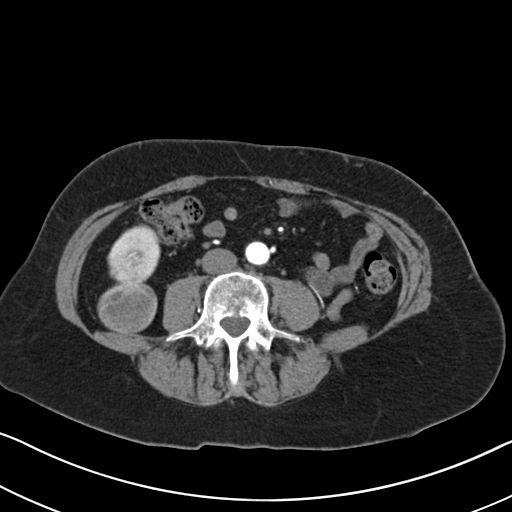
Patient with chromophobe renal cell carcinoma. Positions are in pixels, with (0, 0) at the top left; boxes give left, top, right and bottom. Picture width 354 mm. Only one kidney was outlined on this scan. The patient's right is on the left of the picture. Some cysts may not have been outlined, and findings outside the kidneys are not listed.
FINDINGS:
1. Right renal mass: 42 × 37 mm; <box>98 279 156 334</box>.
2. The right kidney is seen (46 mm in long axis); <box>107 224 159 283</box>.
Axial slice of a contrast-enhanced CT (arterial phase), soft-tissue window (W 400, L 40).